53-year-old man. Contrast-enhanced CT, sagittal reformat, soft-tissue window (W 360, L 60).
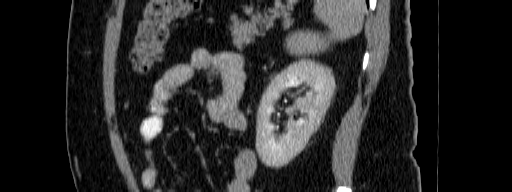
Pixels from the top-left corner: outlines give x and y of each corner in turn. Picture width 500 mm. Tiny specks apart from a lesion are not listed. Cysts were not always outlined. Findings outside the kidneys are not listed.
The left kidney is seen (116 mm in long axis, averaging 105 HU); <outline>298 59 314 59 330 67 336 89 318 129 311 135 306 147 286 165 272 168 261 162 255 146 257 108 261 95 270 79</outline>.